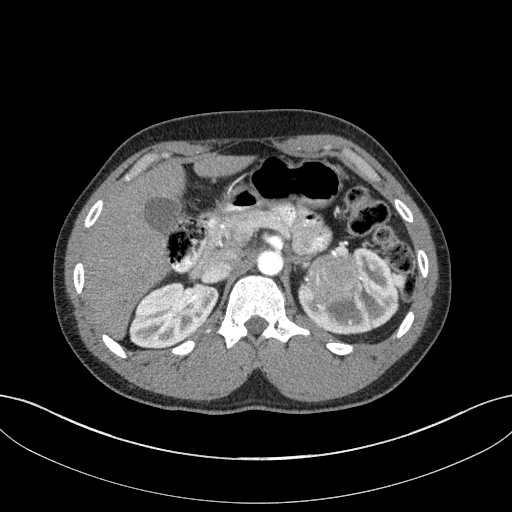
Axial slice of an arterial-phase CT, soft-tissue window (W 400, L 40).
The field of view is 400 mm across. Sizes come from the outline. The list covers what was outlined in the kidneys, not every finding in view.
Right kidney: 78 mm in long axis. Tumor in the left kidney: 44 × 41 mm. Left kidney (part 1 of 2): 6 × 2 mm. The left kidney (part 2 of 2) is seen.
The tumor in the left kidney proved to be chromophobe renal cell carcinoma.